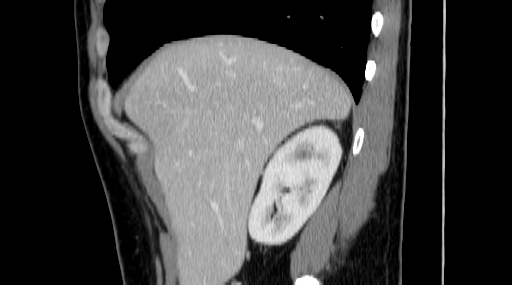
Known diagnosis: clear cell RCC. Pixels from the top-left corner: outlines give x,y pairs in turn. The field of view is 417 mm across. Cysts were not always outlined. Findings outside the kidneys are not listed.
Right kidney: 11.2 × 5.4 cm; outline (309,126,328,126,337,135,342,154,320,204,296,235,283,244,259,244,254,241,249,231,251,206,258,192,267,163,278,147,301,129). Edge of the region outlined for the tumor in the right kidney: outline (300,141,307,141,315,148,311,158,303,161,298,161,293,158,290,152,291,147).
Contrast-enhanced CT, sagittal reformat, soft-tissue window (W 360, L 60).